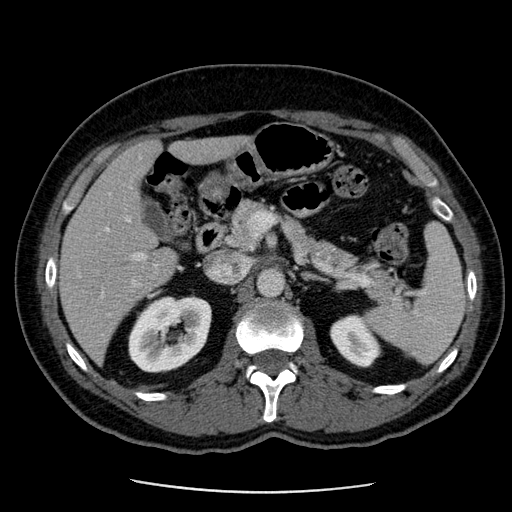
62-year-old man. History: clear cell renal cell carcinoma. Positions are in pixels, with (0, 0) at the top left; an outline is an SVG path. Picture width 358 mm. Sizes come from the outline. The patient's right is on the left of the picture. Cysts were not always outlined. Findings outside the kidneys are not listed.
- Right kidney: 6.8 cm in long axis; outline M166 296H194L207 300L211 310L207 338L201 351L187 363L170 370L151 372L140 369L133 363L129 354L130 332L138 314L151 301Z
- Left kidney: 4.0 × 3.0 cm; outline M347 315H359L377 339L381 350L380 354L369 366L352 364L332 342L329 332L331 324Z
Axial slice of a contrast-enhanced CT, soft-tissue window.